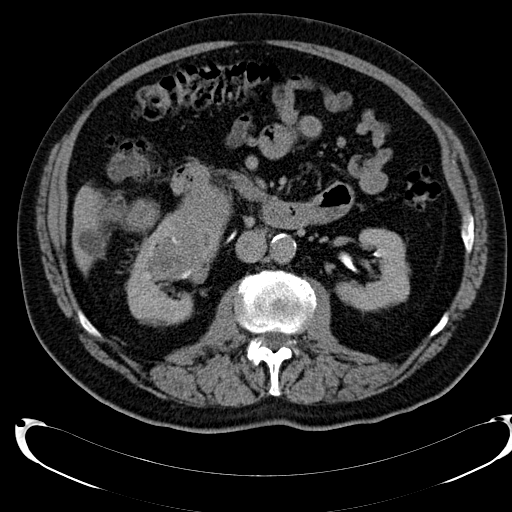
Picture 1: Delayed-phase CT, axial slice, soft-tissue window (W 360, L 60).
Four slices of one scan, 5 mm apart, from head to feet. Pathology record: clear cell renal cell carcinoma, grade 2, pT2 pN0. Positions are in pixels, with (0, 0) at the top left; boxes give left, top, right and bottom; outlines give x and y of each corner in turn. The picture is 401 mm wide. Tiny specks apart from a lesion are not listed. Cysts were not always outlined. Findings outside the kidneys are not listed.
The picture shows a tumor in the right kidney (part 1 of 2), 46 mm in long axis; <outline>138 199 148 199 158 204 159 215 152 227 143 232 127 229 121 223 106 219 101 214 103 207 111 203 123 203 128 206</outline>. Tumor in the right kidney (part 2 of 2): 88 × 50 mm, about 55 HU; <outline>206 184 224 190 230 198 232 212 204 280 194 281 186 274 172 281 155 279 148 268 147 260 154 246 164 235 163 219 177 209 183 196 189 191</outline>. Right kidney (part 1 of 2): about 80 HU; <outline>162 220 163 235 146 260 147 268 154 279 171 282 170 286 175 293 193 292 193 309 189 319 178 324 152 325 141 323 132 315 127 303 125 284 144 238</outline>. Right kidney (part 2 of 2): <outline>187 275 194 282 201 282 204 280 202 282 194 283 187 279 178 280</outline>. The picture shows the left kidney (part 1 of 2), <outline>350 256 352 258 358 272 352 271 345 265 345 263 348 262</outline>. The left kidney (part 2 of 2) is seen (averaging 80 HU); <outline>368 228 385 229 395 232 405 245 405 260 410 271 409 293 406 301 398 304 362 311 342 301 334 288 337 283 352 280 364 285 378 280 381 273 377 262 371 263 371 274 359 261 374 258 373 250 363 249 359 246 359 236</outline>.
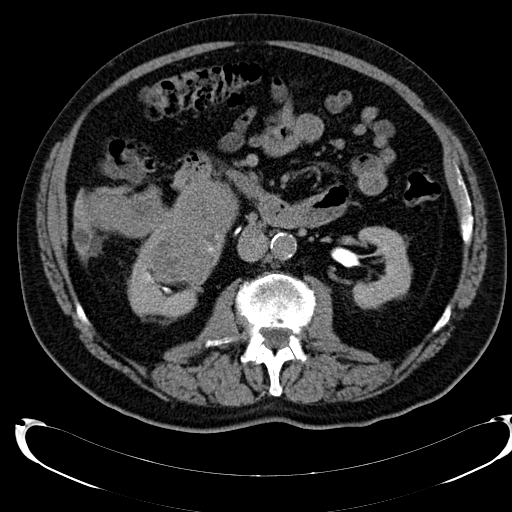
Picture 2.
The picture shows a tumor in the right kidney, 118 × 81 mm, averaging 55 HU; <outline>196 179 211 179 225 183 237 197 237 215 226 234 218 259 206 280 198 283 172 283 154 279 147 261 152 236 127 237 115 231 103 230 92 220 88 210 89 200 96 192 108 189 121 190 128 196 144 192 151 185 160 189 161 202 170 208 179 192</outline>. The picture shows the right kidney, about 80 HU; <outline>149 236 152 236 146 261 154 279 179 283 168 285 174 292 185 287 181 283 203 282 202 290 196 294 196 304 191 311 172 320 161 315 141 317 134 312 128 300 127 280 139 249</outline>. Left kidney: 66 mm in long axis, about 85 HU; <outline>366 227 386 227 396 231 406 244 407 259 412 268 410 284 407 292 401 298 389 300 377 307 363 308 354 303 351 289 358 281 377 280 378 275 383 272 385 264 382 261 375 261 380 256 370 256 360 259 361 265 347 267 351 263 351 252 367 255 372 253 376 248 370 243 365 247 353 244 351 241 357 238 358 232</outline>.
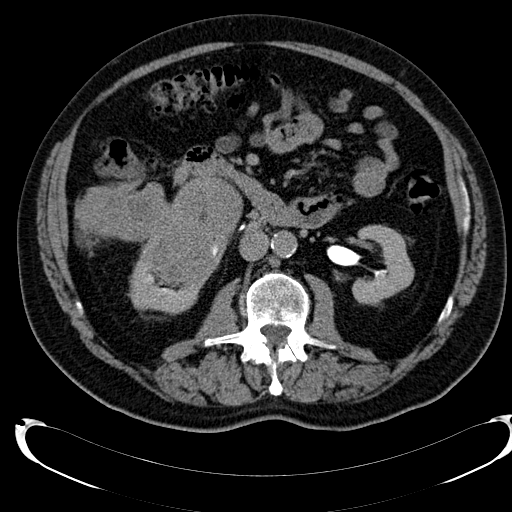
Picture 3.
Tumor in the right kidney: 128 mm in long axis, averaging 55 HU; <outline>214 175 233 184 242 201 241 214 216 268 203 284 190 286 181 283 173 285 160 282 148 266 142 242 96 235 84 227 79 213 80 201 91 188 112 183 126 183 136 190 140 191 147 183 155 182 162 187 165 199 170 202 185 182 194 177</outline>. The picture shows the right kidney, averaging 85 HU; <outline>143 245 148 266 160 282 173 286 202 285 196 301 189 309 171 314 153 309 139 310 133 305 127 294 129 279</outline>. Left kidney (part 1 of 2): 13 mm in long axis; <outline>351 251 361 255 360 264 351 265 354 258</outline>. Left kidney (part 2 of 2): 65 × 49 mm, mean 85 HU; <outline>379 224 395 229 404 238 414 275 406 287 379 304 361 304 352 294 352 284 357 278 372 278 372 270 384 269 386 266 377 244 374 243 372 251 351 243 351 240 356 237 361 228</outline>.
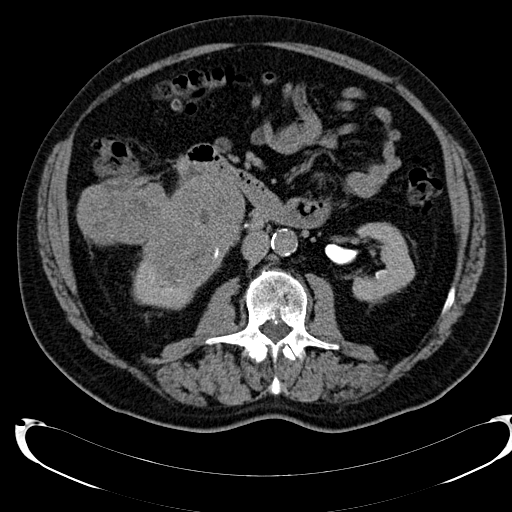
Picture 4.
A tumor in the right kidney is seen (132 × 87 mm, about 55 HU); <outline>206 172 232 180 244 201 237 242 230 247 207 281 192 287 160 282 145 258 142 245 119 241 99 244 83 233 77 216 82 192 115 178 136 179 139 186 160 183 169 195 189 174</outline>. The picture shows the right kidney, mean 85 HU; <outline>143 253 160 282 186 288 198 286 189 304 180 309 139 304 134 301 131 292 133 276</outline>. The left kidney (part 1 of 3) is seen (10 mm in long axis); <box>351 249 358 261</box>. Left kidney (part 2 of 3): 8 × 4 mm; <box>369 246 374 256</box>. The picture shows the left kidney (part 3 of 3), averaging 80 HU; <outline>386 222 395 226 404 238 415 274 413 280 399 291 378 302 370 303 353 296 353 281 350 276 360 269 361 273 372 277 375 271 384 268 384 264 380 259 381 249 378 242 373 238 365 242 353 243 351 238 356 237 356 231 367 223</outline>.